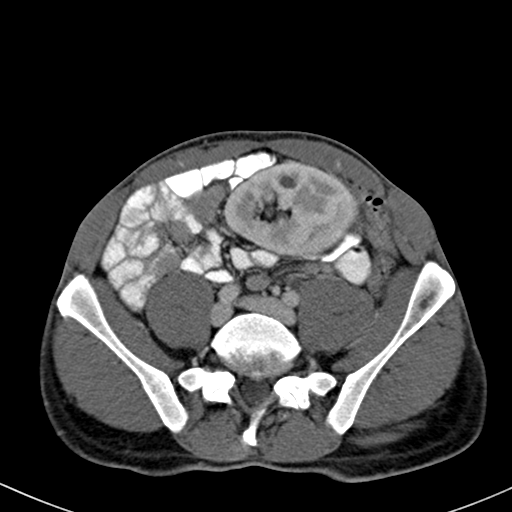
Picture 1: Axial slice of a contrast-enhanced CT, soft-tissue window.
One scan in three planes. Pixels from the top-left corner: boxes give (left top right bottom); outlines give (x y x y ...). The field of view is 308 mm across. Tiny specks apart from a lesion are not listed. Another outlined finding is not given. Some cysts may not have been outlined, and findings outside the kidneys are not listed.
The picture shows the outer part of the renal cyst, 4 × 3 mm; box (247 193 252 198). A left renal cyst (no. 1) is seen (11 × 7 mm); outline (283 176 288 176 293 177 296 182 296 184 292 187 284 187 280 185 279 181 280 178). The left kidney is seen (81 × 57 mm); outline (292 161 316 167 338 177 357 201 358 215 331 247 301 254 281 254 258 246 228 227 224 215 227 199 234 189 255 174 275 164).
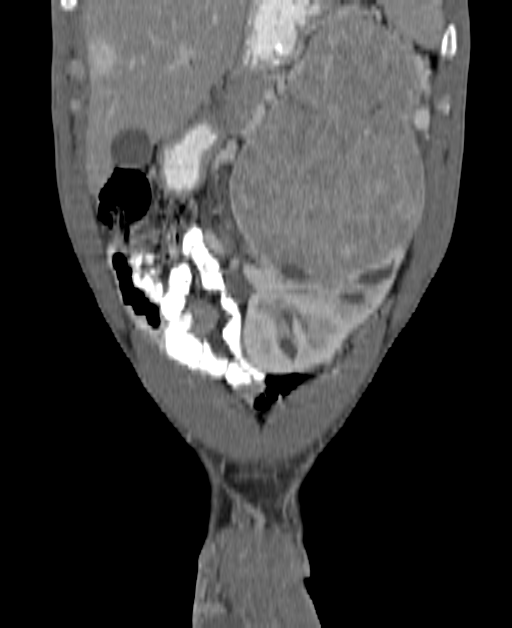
Picture 2: Coronal reformat of a contrast-enhanced CT, soft-tissue window.
Left renal cyst (no. 1): 14 × 8 mm; outline (288 339 296 345 296 357 291 358 279 346 280 340). The picture shows the left kidney, 102 mm in long axis; outline (393 276 393 282 383 302 349 334 328 362 304 373 268 373 245 356 243 342 245 310 250 296 264 285 276 279 284 284 312 284 320 279 334 279 343 284 351 284 357 280 363 284 375 284).
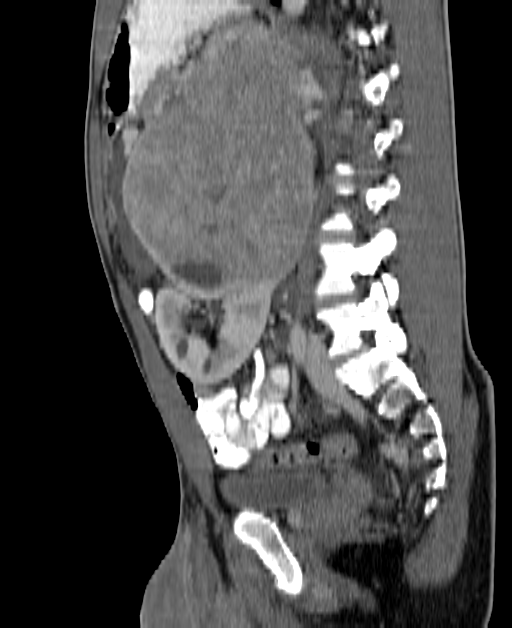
Picture 3: Contrast-enhanced CT, sagittal reformat, soft-tissue window.
A left renal cyst (no. 1) is seen (12 × 6 mm); outline (183 339 186 341 187 351 185 357 182 358 178 356 177 346 179 340). Left renal cyst (no. 2): 9 × 6 mm; outline (205 359 209 359 211 361 211 367 207 372 204 372 203 364). The picture shows the left kidney, 81 × 69 mm; outline (170 274 179 282 188 284 207 294 223 294 248 284 263 284 270 279 277 281 266 327 241 367 230 377 219 383 191 382 185 375 177 372 161 347 154 322 156 295 168 283 168 275).
Over the whole scan the left renal cyst (no. 1) measures 11 × 7 mm across and 12 mm from top to bottom, about 0.5 mL.